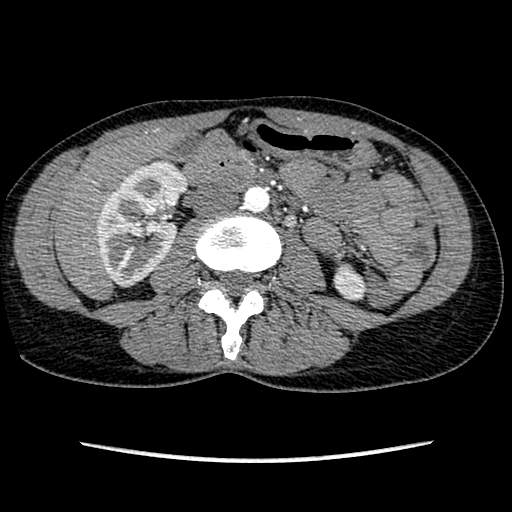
Picture 1: Contrast-enhanced CT (arterial phase), axial slice, soft-tissue window.
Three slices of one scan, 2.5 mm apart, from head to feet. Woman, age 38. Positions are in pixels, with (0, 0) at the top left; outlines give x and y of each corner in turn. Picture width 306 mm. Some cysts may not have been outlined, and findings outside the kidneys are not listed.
FINDINGS:
1. The picture shows the right kidney, 80 × 48 mm; <outline>155 161 166 161 180 169 187 183 186 191 178 199 177 212 172 219 177 229 175 239 166 256 148 276 131 286 120 286 105 271 100 257 97 236 99 213 105 199 128 174</outline>.
2. The left kidney is seen (26 mm in long axis); <outline>340 262 349 263 363 278 365 289 362 299 358 300 346 299 335 289 334 276 336 268</outline>.
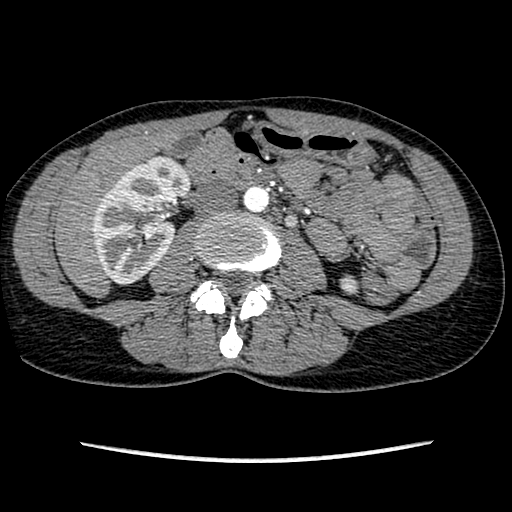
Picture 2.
FINDINGS:
1. The right kidney is seen (82 × 49 mm); <outline>154 157 170 158 180 164 190 180 186 195 179 199 178 211 168 219 175 226 175 235 166 254 147 275 132 284 120 285 110 279 100 264 93 234 95 211 104 193 129 169</outline>.
2. The picture shows the left kidney, 16 × 12 mm; <outline>344 273 349 273 358 280 359 289 358 295 347 295 341 290 339 285 339 278</outline>.
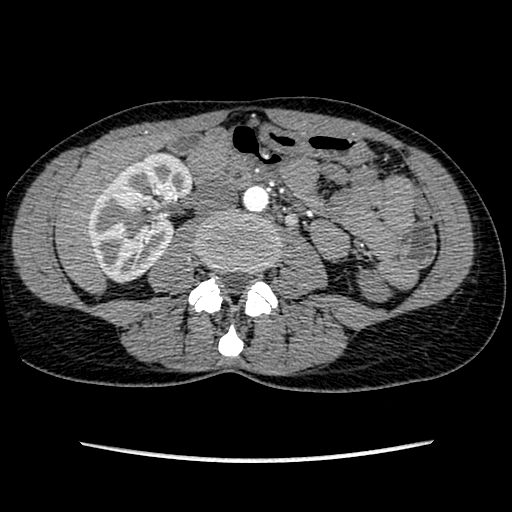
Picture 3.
FINDINGS:
1. The edge of the tumor in the lower pole of the right kidney is seen (15 × 10 mm); <outline>103 212 112 213 118 216 118 218 110 223 107 229 100 231 97 230 99 216</outline>.
2. The right kidney is seen (84 × 51 mm); <outline>152 153 171 154 185 164 192 179 191 190 182 199 180 211 171 217 171 241 162 256 136 279 119 282 110 279 95 257 88 232 89 216 95 199 118 172</outline>.